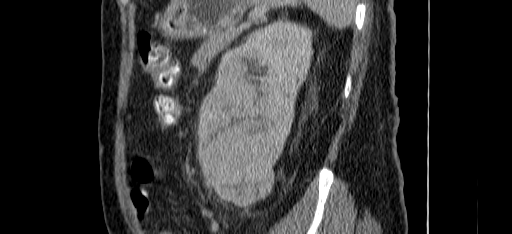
Sagittal reformat of a contrast-enhanced CT, soft-tissue window (W 360, L 60).
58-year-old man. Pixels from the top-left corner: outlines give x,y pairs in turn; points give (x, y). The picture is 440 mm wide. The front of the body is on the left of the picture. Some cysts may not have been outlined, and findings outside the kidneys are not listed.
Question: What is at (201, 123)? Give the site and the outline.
Answer: Left kidney (part 1 of 2), 14 mm in long axis; outline (199,112,202,115,202,123,200,128,198,128).
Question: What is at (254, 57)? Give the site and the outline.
Answer: Left kidney (part 2 of 2), mean 90 HU; outline (279,19,288,19,310,28,311,61,294,105,280,84,274,79,254,81,242,74,235,74,223,83,215,85,216,70,223,54,240,44,253,31).
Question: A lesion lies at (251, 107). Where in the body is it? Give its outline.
Answer: Cyst in the left kidney, 114 × 82 mm; outline (234,75,242,75,253,82,273,80,278,82,289,96,294,115,282,152,272,166,274,181,270,193,246,207,238,207,223,200,213,189,206,186,196,155,197,130,203,123,200,109,203,98,214,86,223,83).